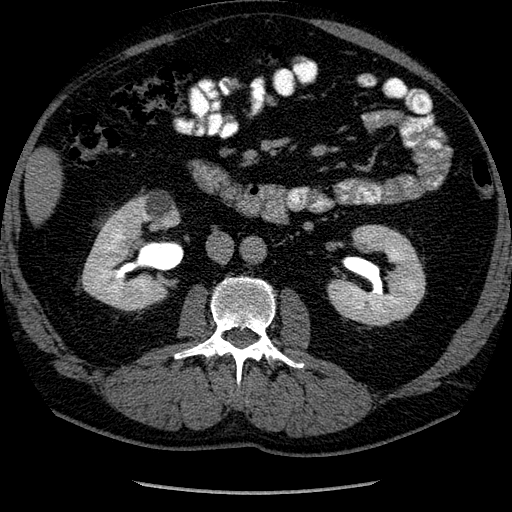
Contrast-enhanced CT (delayed phase), axial slice, soft-tissue window.
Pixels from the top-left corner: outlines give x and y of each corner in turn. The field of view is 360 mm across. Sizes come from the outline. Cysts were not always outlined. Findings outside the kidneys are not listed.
- Right kidney: 88 × 69 mm; <outline>147 193 143 207 151 219 157 221 164 217 172 210 174 203 179 212 179 224 165 230 150 231 146 224 142 227 142 236 145 239 156 240 164 237 175 241 165 250 162 256 165 262 174 267 163 273 170 279 166 298 160 303 137 311 125 311 100 302 82 288 80 278 86 257 102 222 129 199</outline>
- Right renal cyst: 22 mm in long axis; <outline>161 190 166 192 171 197 173 203 172 208 169 213 166 214 164 217 161 219 156 220 151 219 146 214 144 206 146 197 148 192 151 191</outline>
- Left kidney: 73 × 71 mm; <outline>363 225 383 225 399 232 413 245 425 274 425 293 412 314 385 325 371 326 344 318 327 297 326 285 335 277 335 268 346 273 348 279 361 284 365 290 371 289 364 279 342 267 341 260 348 255 363 257 378 264 382 277 386 270 391 268 384 254 363 253 352 244 352 231</outline>